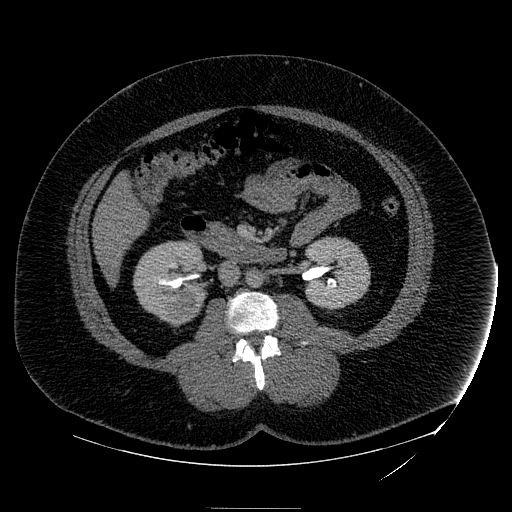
Axial slice of a contrast-enhanced CT, soft-tissue window (W 400, L 90).
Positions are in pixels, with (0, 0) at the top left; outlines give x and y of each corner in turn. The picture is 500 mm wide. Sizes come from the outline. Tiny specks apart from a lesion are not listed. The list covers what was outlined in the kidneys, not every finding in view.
- Right kidney: 8.4 × 7.4 cm, mean 125 HU; <outline>167 241 189 241 200 247 206 264 200 278 206 282 206 295 200 310 193 290 185 287 170 294 162 308 166 316 172 320 172 325 141 307 133 289 133 275 138 260 151 247</outline>
- Tumor in the right kidney: 4.0 cm in long axis, averaging 85 HU; <outline>187 288 193 290 196 294 196 305 199 307 199 311 196 316 194 317 192 319 185 322 181 322 178 326 174 326 172 324 172 320 166 316 164 313 163 308 165 300 170 294 177 290</outline>
- Left kidney: 7.4 × 7.2 cm, about 145 HU; <outline>323 237 343 237 357 244 369 265 370 283 366 293 355 302 336 309 313 304 307 300 304 291 306 282 302 275 303 263 307 258 305 250 308 245</outline>
The tumor in the right kidney proved to be renal cell carcinoma of the clear cell type.